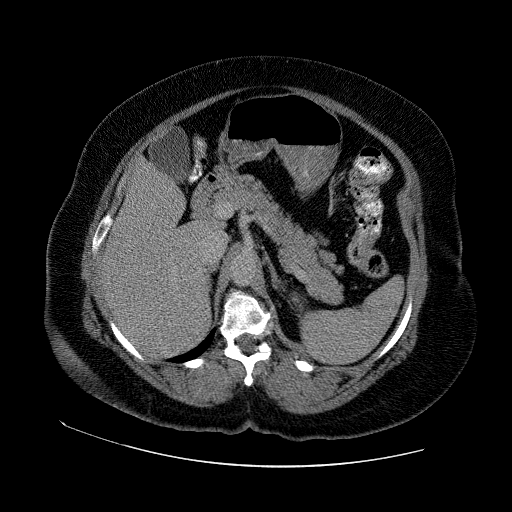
Picture 1: Delayed-phase CT, axial slice, soft-tissue window (W 400, L 90).
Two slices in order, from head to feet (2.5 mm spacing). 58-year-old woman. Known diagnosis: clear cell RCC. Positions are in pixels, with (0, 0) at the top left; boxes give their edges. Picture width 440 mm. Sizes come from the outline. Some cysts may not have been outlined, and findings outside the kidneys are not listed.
- Left kidney: 17 × 9 mm, about 25 HU; box (left=292, top=293, right=303, bottom=310)
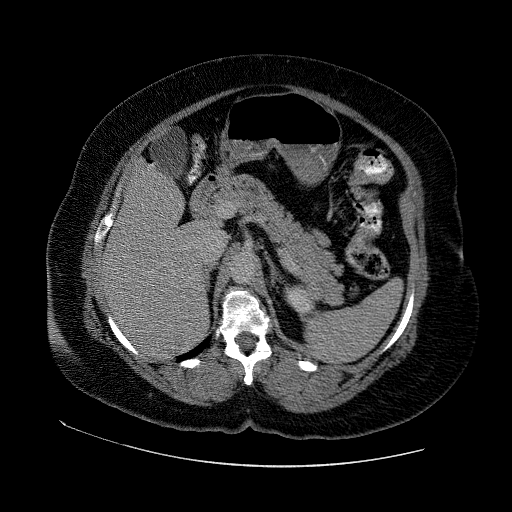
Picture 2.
- Left kidney: 34 × 23 mm, mean 105 HU; box (left=283, top=284, right=318, bottom=316)